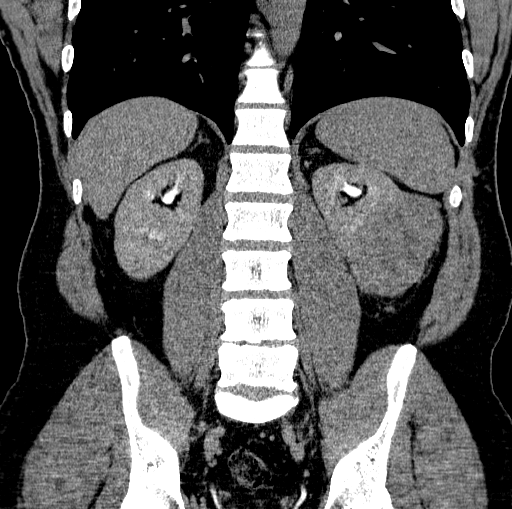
Coronal reformat of a delayed-phase CT, soft-tissue window (W 300, L 70).
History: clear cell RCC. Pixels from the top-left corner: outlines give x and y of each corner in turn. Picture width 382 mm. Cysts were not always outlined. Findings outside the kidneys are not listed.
- Right kidney: 9.9 × 5.6 cm, mean 90 HU; <outline>182 158 193 159 201 168 203 181 197 218 187 238 163 269 145 278 131 276 119 263 114 243 115 217 127 190 159 165</outline>
- Left kidney: about 90 HU; <outline>345 162 369 165 385 173 404 193 366 209 353 232 342 243 336 243 313 194 314 172 328 164</outline>
- Mass in the left kidney: 8.8 × 6.3 cm, about 60 HU; <outline>406 193 434 199 439 204 437 209 442 221 442 229 437 248 433 250 427 260 422 278 399 295 388 296 362 291 349 263 341 252 340 245 353 232 362 213 379 202 399 198</outline>